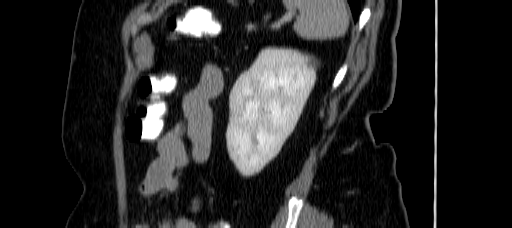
Delayed-phase CT, sagittal reformat, soft-tissue window (W 400, L 90).
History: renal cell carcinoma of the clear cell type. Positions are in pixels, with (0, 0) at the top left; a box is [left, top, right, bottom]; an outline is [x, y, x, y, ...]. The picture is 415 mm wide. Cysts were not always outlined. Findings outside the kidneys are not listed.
- Left kidney: 113 mm in long axis, about 180 HU; outline [267, 46, 287, 46, 313, 56, 306, 63, 315, 71, 315, 82, 291, 134, 277, 156, 257, 174, 246, 177, 240, 174, 230, 159, 226, 140, 229, 96, 233, 83]
- Outer part of the left renal cyst: 10 × 9 mm; box [307, 59, 318, 69]